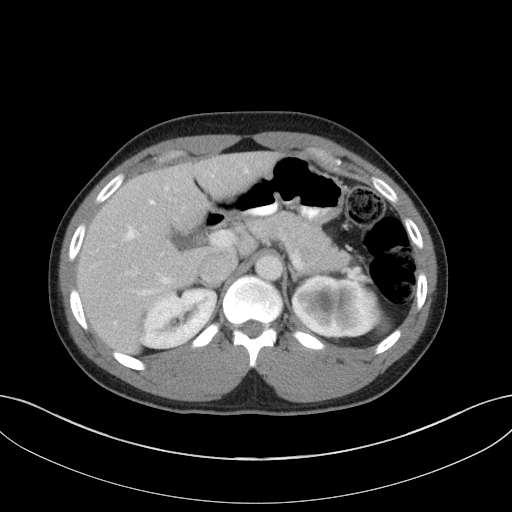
Contrast-enhanced CT (venous phase), axial slice, soft-tissue window (W 400, L 50).
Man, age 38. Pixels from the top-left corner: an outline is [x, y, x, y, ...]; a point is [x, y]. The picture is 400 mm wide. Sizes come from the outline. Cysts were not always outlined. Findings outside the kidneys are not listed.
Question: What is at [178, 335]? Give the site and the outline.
Answer: Right kidney, 70 × 41 mm; outline [196, 287, 215, 292, 217, 297, 212, 314, 192, 338, 176, 347, 155, 348, 142, 345, 143, 321, 147, 310, 155, 301, 172, 292, 180, 295, 187, 289].
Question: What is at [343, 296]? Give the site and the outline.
Answer: Left kidney, 70 mm in long axis; outline [355, 267, 360, 267, 369, 276, 366, 286, 377, 299, 379, 314, 372, 329, 352, 337, 325, 337, 308, 328, 294, 312, 291, 301, 294, 291, 308, 277, 320, 275, 339, 278].